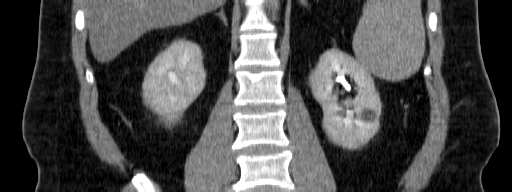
Contrast-enhanced CT, coronal reformat, soft-tissue window (W 360, L 60).
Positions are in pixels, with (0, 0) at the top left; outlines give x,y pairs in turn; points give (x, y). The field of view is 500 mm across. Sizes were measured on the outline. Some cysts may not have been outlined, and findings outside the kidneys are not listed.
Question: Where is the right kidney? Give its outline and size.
Answer: Outline (182,38,200,47,206,73,205,82,180,120,168,127,143,102,142,82,154,56,171,41), 8.9 cm in long axis, about 110 HU.
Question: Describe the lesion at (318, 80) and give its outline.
Answer: Edge of the left renal mass, 1.9 cm in long axis; outline (310,72,318,72,326,80,326,83,314,89,312,88,309,82).
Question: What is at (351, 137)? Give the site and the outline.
Answer: Left kidney, 10.3 cm in long axis, averaging 115 HU; outline (334,47,352,56,369,72,382,103,378,132,362,147,352,150,327,138,322,124,323,110,311,89,327,83,321,74,313,70,321,53).